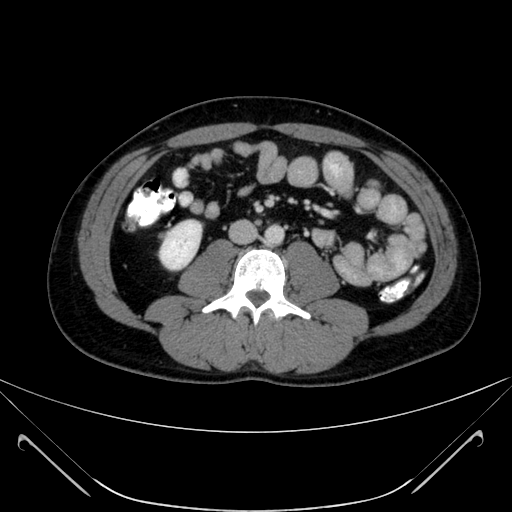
Picture 1: Venous-phase CT, axial slice, soft-tissue window (W 360, L 60).
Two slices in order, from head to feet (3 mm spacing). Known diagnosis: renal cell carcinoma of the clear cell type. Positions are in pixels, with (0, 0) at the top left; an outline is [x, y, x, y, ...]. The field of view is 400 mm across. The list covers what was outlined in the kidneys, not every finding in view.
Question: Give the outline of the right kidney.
Answer: Outline [186, 219, 194, 219, 199, 221, 203, 227, 198, 250, 193, 259, 179, 271, 171, 271, 166, 269, 161, 264, 157, 253, 161, 242, 167, 236, 166, 231], 46 × 29 mm, about 185 HU.
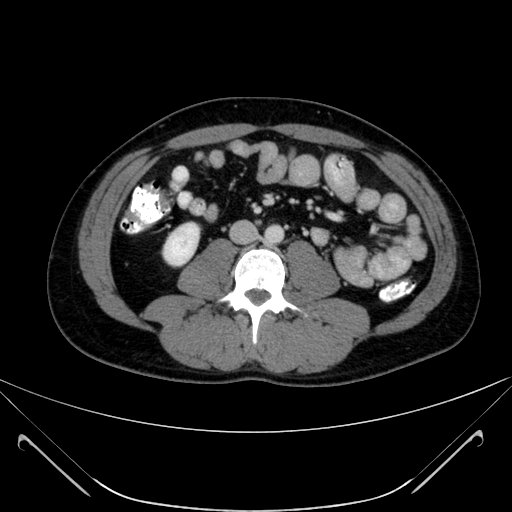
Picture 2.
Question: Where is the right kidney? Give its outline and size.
Answer: Outline [194, 222, 200, 228, 200, 236, 196, 250, 189, 261, 183, 265, 174, 267, 168, 265, 161, 253, 168, 234, 183, 223], 40 × 26 mm, averaging 180 HU.